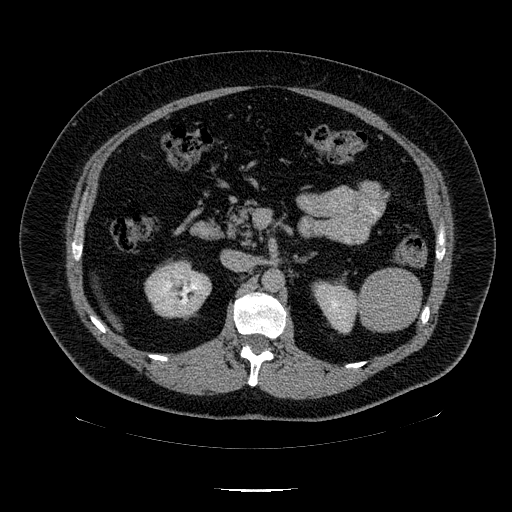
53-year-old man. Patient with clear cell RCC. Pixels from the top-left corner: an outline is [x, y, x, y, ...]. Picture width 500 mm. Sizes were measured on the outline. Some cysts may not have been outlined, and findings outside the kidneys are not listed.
- Right kidney: 66 mm in long axis, averaging 110 HU; outline [171, 260, 187, 260, 192, 269, 209, 277, 210, 293, 193, 316, 168, 318, 154, 311, 145, 293, 144, 284, 157, 267]
- Edge of the tumor in the upper pole of the left kidney: 18 × 11 mm; outline [319, 280, 326, 282, 326, 285, 319, 294, 313, 295, 311, 287, 313, 282]
- Left kidney: 54 mm in long axis, mean 110 HU; outline [327, 282, 344, 284, 356, 295, 357, 311, 352, 328, 348, 333, 338, 332, 330, 326, 314, 296, 322, 290]
Axial slice of a contrast-enhanced CT, soft-tissue window (W 360, L 60).